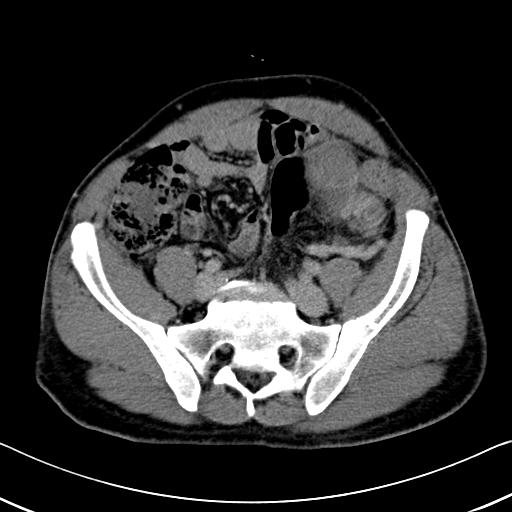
Picture 1: Delayed-phase CT, axial slice, soft-tissue window (W 300, L 70).
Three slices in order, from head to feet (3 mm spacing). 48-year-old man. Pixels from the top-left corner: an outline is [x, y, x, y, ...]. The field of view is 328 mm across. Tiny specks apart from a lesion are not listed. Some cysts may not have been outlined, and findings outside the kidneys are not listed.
The edge of the mass in the left kidney is seen (6.6 × 3.7 cm); outline [327, 136, 347, 140, 356, 160, 359, 196, 372, 215, 375, 224, 368, 224, 358, 219, 336, 223, 324, 218, 317, 200, 310, 193, 309, 183, 305, 177, 304, 159, 301, 154, 307, 146].
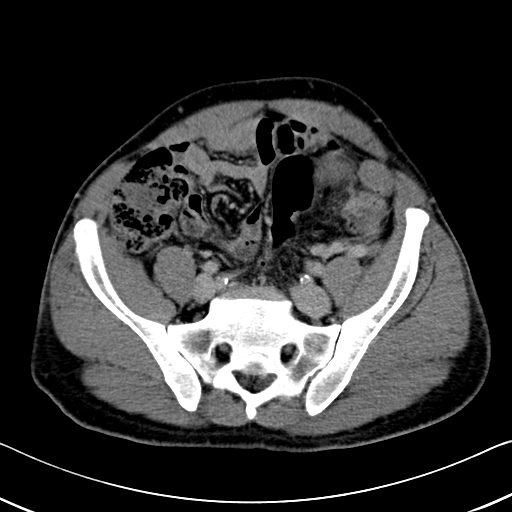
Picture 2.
The outer part of the mass in the left kidney is seen (3.8 × 2.6 cm); outline [344, 149, 351, 160, 354, 177, 347, 193, 343, 195, 348, 198, 340, 208, 332, 203, 331, 199, 335, 192, 340, 191, 342, 187, 316, 187, 314, 179, 316, 166, 314, 160, 329, 151].
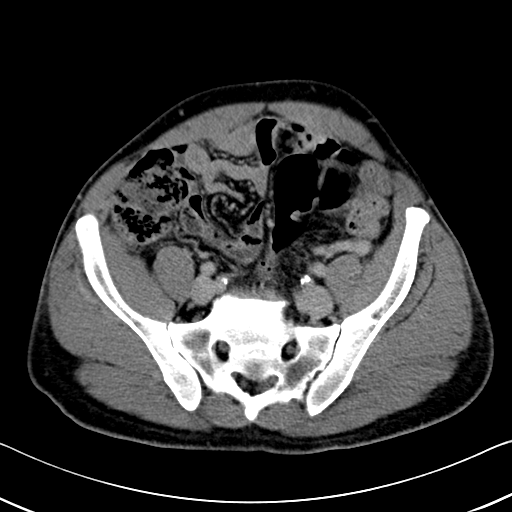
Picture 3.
Outer part of the mass in the left kidney: 1.7 × 1.3 cm; outline [333, 157, 338, 165, 342, 167, 342, 169, 335, 165, 328, 167, 325, 170, 320, 180, 323, 170, 321, 163].